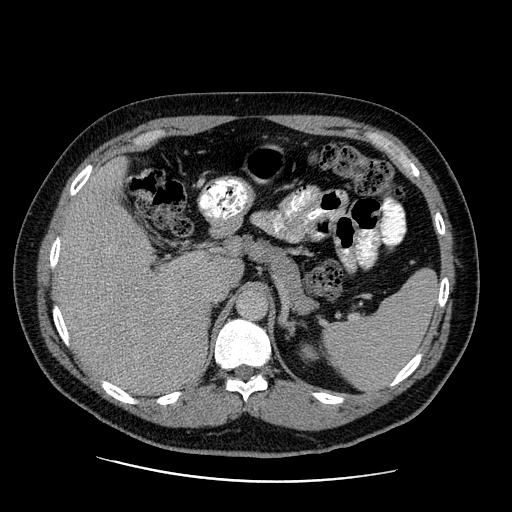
Picture 1: Delayed-phase CT, axial slice, soft-tissue window (W 360, L 60).
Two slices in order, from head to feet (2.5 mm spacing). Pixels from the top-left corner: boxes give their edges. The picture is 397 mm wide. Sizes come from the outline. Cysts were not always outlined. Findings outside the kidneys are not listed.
The picture shows the left kidney, 17 × 11 mm; box (left=301, top=343, right=319, bottom=360).
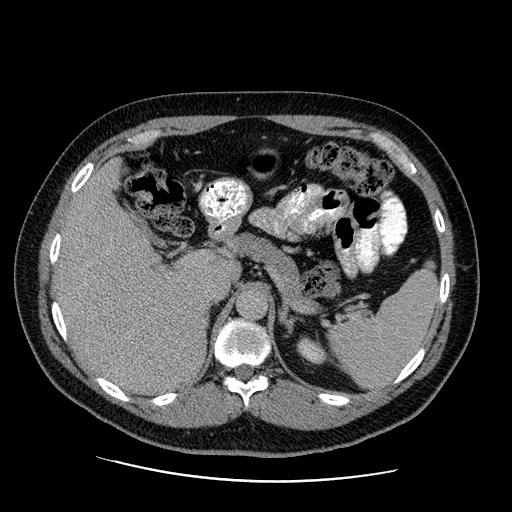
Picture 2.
The picture shows the left kidney, 27 × 17 mm; box (left=297, top=337, right=327, bottom=364).